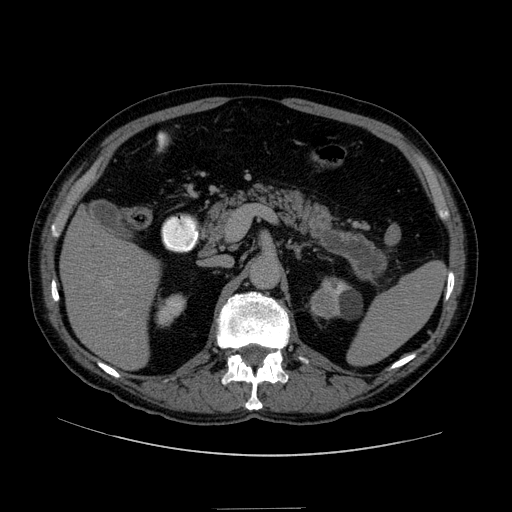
Axial slice of a contrast-enhanced CT, soft-tissue window (W 450, L 110).
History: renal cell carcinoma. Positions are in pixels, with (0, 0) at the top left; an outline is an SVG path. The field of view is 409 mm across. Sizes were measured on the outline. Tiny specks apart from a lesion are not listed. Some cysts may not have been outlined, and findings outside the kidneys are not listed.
[{"finding": "right kidney", "details": "3.3 × 2.0 cm", "outline": "M175 293H181L186 299V305L183 311L175 318L170 326L164 327H158L154 318L157 309V305L158 301L171 294Z"}, {"finding": "mass in the upper pole of the left kidney", "details": "4.4 × 2.5 cm", "outline": "M319 287L330 288L337 295L343 290L353 288L359 292L362 305L361 314L350 319L337 315L329 318L315 316L310 313L307 305L312 294Z"}, {"finding": "left kidney", "outline": "M333 276L345 280L352 287L343 290L337 294L330 287L320 285L323 277Z"}]